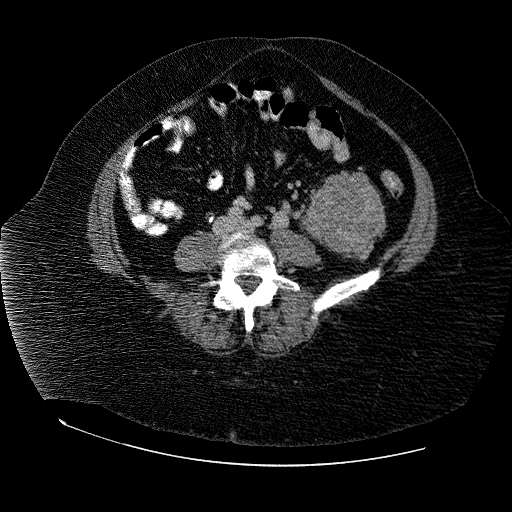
Picture 1: Axial slice of a contrast-enhanced CT (delayed phase), soft-tissue window.
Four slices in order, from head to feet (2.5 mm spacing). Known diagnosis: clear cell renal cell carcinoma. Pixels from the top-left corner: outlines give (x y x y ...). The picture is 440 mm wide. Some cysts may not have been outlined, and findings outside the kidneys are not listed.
- Tumor in the left kidney: 7.8 cm in long axis; outline (342 172 350 175 363 173 379 194 385 217 385 228 381 235 376 237 372 249 363 259 352 253 329 250 301 228 300 220 306 214 312 197 330 175)
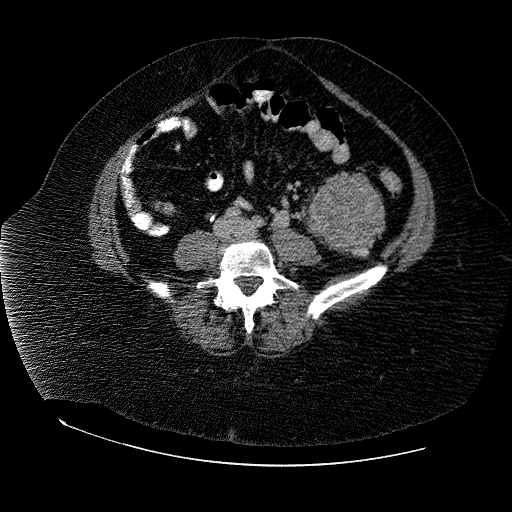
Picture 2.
- Tumor in the left kidney: 7.6 cm in long axis; outline (361 173 380 195 384 211 384 229 375 237 366 256 358 255 356 250 331 249 323 239 307 229 306 219 313 196 326 178 333 175)
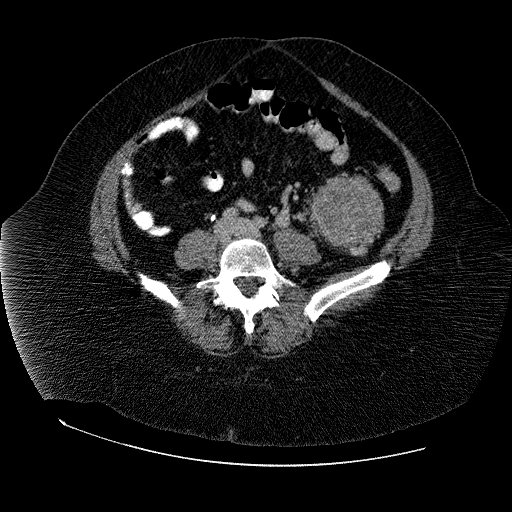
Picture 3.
- Tumor in the left kidney: 7.0 × 6.4 cm; outline (342 174 350 177 361 175 380 197 383 228 365 251 358 245 347 248 333 246 313 228 310 218 313 197 329 178)
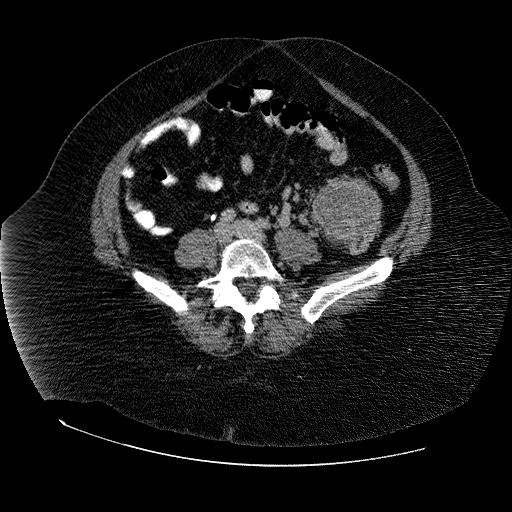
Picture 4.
- Tumor in the left kidney: 6.5 × 5.7 cm; outline (338 177 347 179 358 178 376 191 381 205 380 230 373 240 365 243 333 243 326 238 318 223 313 222 313 200 328 180)